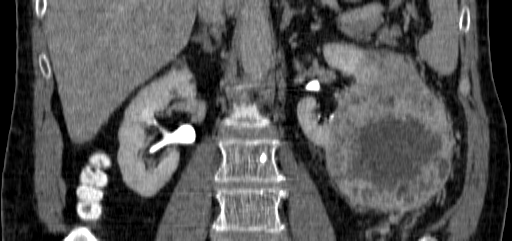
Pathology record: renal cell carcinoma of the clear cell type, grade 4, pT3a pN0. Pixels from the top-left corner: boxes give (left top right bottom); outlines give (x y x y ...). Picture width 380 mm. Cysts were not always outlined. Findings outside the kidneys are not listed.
Right kidney: mean 160 HU; outline (172 67 175 70 181 71 187 67 195 85 193 98 180 110 156 119 162 127 174 134 179 154 178 163 169 180 157 193 144 197 125 183 117 160 118 131 124 111 140 89 163 76). Left kidney (part 1 of 2): outline (325 43 355 45 360 53 354 84 344 88 350 81 336 70 337 76 332 82 327 84 322 83 322 90 320 92 308 93 319 104 317 109 321 115 320 122 326 115 331 113 333 114 325 130 322 146 319 147 313 145 303 133 298 123 296 110 297 102 309 92 306 89 313 78 310 70 311 61 317 59 320 66 326 68 319 49). The picture shows the left kidney (part 2 of 2), box (333 89 339 100). The picture shows a tumor in the left kidney, 128 × 100 mm, mean 70 HU; outline (360 49 388 49 413 63 425 84 444 101 451 117 456 144 452 156 452 173 443 189 413 212 401 214 373 210 358 212 336 190 326 169 323 144 326 130 334 116 335 94 340 89 355 84).
Contrast-enhanced CT (delayed phase), coronal reformat, soft-tissue window (W 450, L 110).